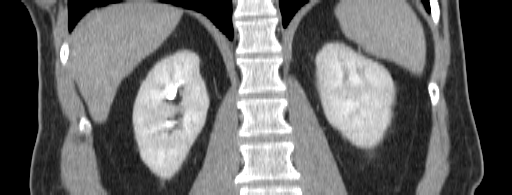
TECHNIQUE: Coronal reformat of a contrast-enhanced CT, soft-tissue window (W 400, L 40).
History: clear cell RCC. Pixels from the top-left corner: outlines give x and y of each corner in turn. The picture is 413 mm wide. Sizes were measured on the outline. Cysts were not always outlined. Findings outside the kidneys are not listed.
FINDINGS:
1. The right kidney is seen (107 × 60 mm, about 155 HU); <outline>177 50 192 50 200 59 199 70 205 81 209 100 205 123 177 172 171 178 162 179 155 175 140 157 132 122 133 106 141 81 158 59</outline>.
2. Left kidney: 94 × 61 mm, mean 150 HU; <outline>331 40 339 40 376 59 387 68 393 81 395 91 392 117 381 141 373 148 360 148 328 123 315 83 314 60 318 50</outline>.